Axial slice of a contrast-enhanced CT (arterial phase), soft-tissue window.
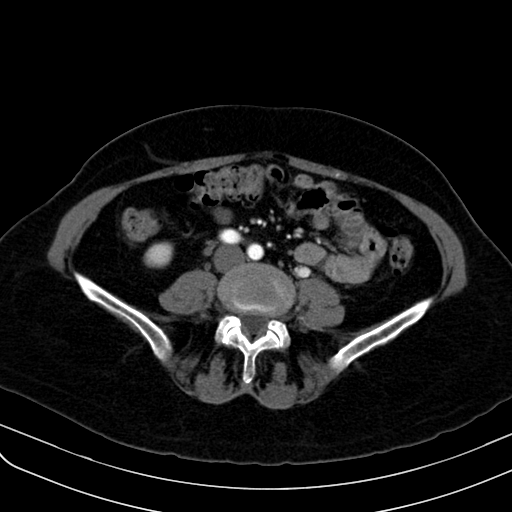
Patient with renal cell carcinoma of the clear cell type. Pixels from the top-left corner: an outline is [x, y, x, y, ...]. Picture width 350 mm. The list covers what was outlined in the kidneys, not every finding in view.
The right kidney is seen (24 mm in long axis); outline [168, 241, 171, 242, 173, 246, 173, 252, 169, 264, 161, 268, 150, 268, 146, 267, 143, 260, 145, 250, 155, 242].